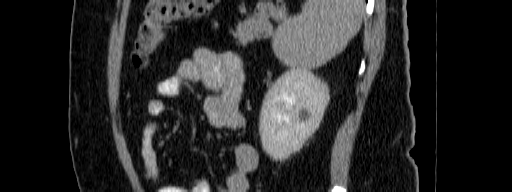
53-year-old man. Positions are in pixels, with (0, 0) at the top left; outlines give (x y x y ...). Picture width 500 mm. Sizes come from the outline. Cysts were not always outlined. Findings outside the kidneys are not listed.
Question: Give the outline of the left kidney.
Answer: Outline (297 67 308 69 328 85 327 107 319 127 299 150 285 160 273 160 263 150 260 139 259 119 264 95 272 82 283 72), 96 × 62 mm.
Contrast-enhanced CT, sagittal reformat, soft-tissue window (W 360, L 60).